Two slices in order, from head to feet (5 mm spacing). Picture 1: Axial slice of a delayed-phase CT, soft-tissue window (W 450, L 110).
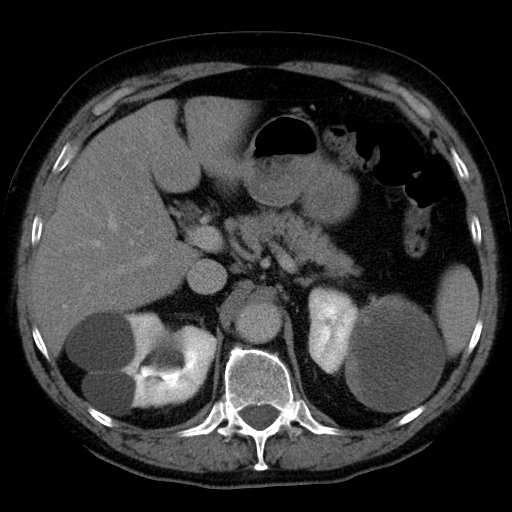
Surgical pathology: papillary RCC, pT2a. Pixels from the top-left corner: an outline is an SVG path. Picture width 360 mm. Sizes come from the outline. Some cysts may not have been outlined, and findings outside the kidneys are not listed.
| Finding | Details | Position |
|---|---|---|
| Right kidney | 76 × 76 mm | outline M136 311L155 312L173 330L189 324L204 327L215 337V350L206 379L192 398L161 407H132L136 382L124 369L134 358L136 344L132 325L125 314Z |
| Left kidney | 63 × 36 mm | outline M318 286L333 287L346 292L358 308L347 338L343 366L335 374L320 369L310 358L307 349L308 296L311 288Z |
| Mass in the left kidney | 84 × 70 mm | outline M400 294L421 307L433 321L444 343L445 361L434 388L426 399L409 409L386 412L372 409L355 397L344 377V358L359 308L373 299Z |
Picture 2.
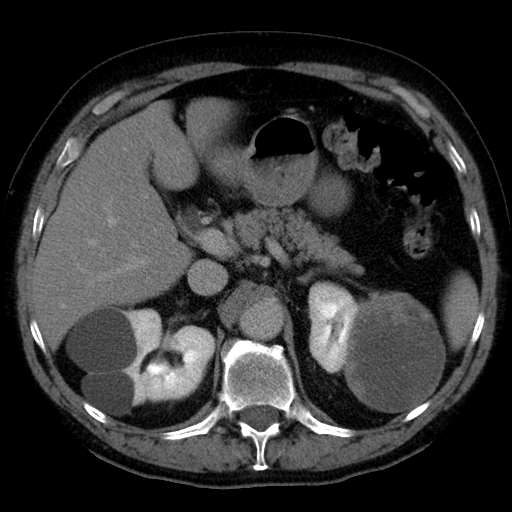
| Finding | Details | Position |
|---|---|---|
| Right kidney | 79 mm in long axis | outline M153 308L158 312L164 330L167 319L174 318L178 319L177 327L191 324L210 331L214 339L213 354L201 383L193 394L180 400L132 405L134 382L125 369L138 354V344L132 324L120 309Z |
| Left kidney | 67 mm in long axis | outline M318 280H330L345 287L355 298L362 300L348 324L343 341V365L337 373L324 371L311 357L308 347V291Z |
| Mass in the left kidney | 87 × 74 mm | outline M397 291L412 295L429 309L445 348V361L441 377L433 393L411 409L402 412H386L373 409L359 401L348 387L342 371L344 364V340L349 324L358 305L369 298L374 292Z |